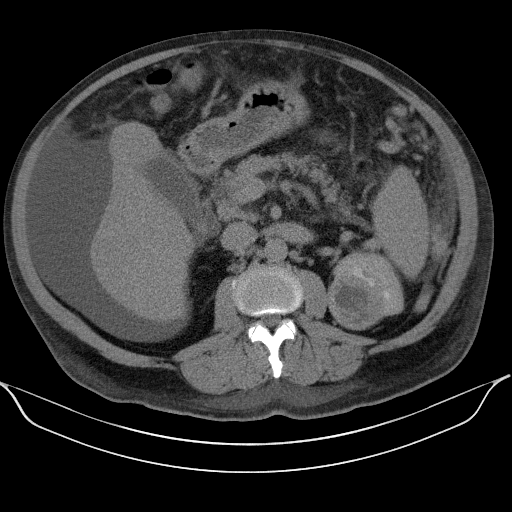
Picture 1: Contrast-enhanced CT (delayed phase), axial slice, soft-tissue window (W 360, L 60).
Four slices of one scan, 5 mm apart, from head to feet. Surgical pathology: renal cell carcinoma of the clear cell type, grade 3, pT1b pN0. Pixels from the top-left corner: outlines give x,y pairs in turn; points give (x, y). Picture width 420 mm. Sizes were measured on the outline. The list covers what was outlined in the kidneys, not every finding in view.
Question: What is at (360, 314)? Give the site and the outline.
Answer: Left renal mass, 51 × 44 mm; outline (352,273,362,277,381,292,384,302,381,316,375,324,365,329,354,330,336,323,328,307,327,291,329,284,343,274).
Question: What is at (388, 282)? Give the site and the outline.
Answer: Left kidney; outline (354,251,375,252,384,256,399,276,403,292,403,309,398,314,380,319,385,300,378,287,351,272,334,279,333,269,336,263).
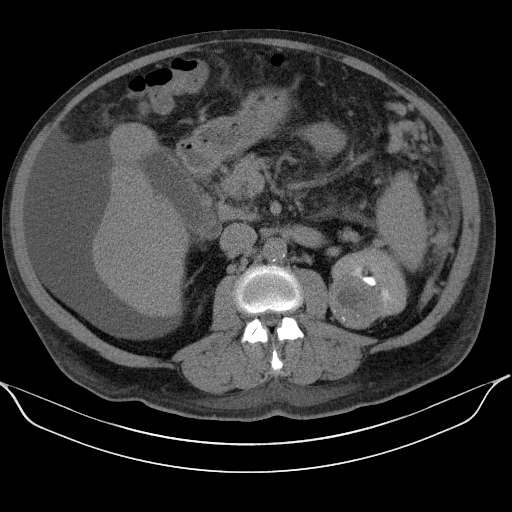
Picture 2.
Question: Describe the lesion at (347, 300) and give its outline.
Answer: Left renal mass, 48 × 40 mm; outline (346,274,355,275,378,289,382,307,378,317,365,328,356,329,341,325,333,316,329,306,329,285).
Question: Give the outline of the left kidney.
Answer: Outline (368,247,387,251,405,276,408,294,404,309,398,314,378,318,383,306,378,289,352,273,333,281,331,268,335,261,349,252).
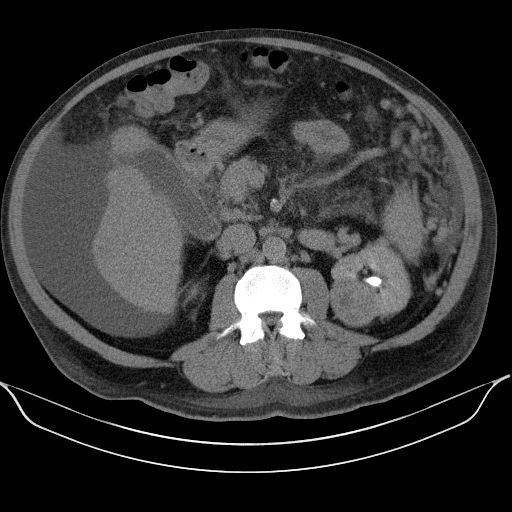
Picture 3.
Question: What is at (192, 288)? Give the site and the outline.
Answer: Right kidney, 23 × 13 mm; outline (202,281,203,288,202,293,198,295,196,298,186,303,184,302,188,283).
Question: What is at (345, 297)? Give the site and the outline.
Answer: Left renal mass, 45 × 39 mm; outline (346,277,356,279,375,290,378,297,378,312,368,325,348,326,335,317,330,292,336,280).
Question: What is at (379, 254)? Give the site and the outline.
Answer: Left kidney; outline (374,240,385,242,399,253,410,278,411,294,407,304,399,312,385,317,376,316,379,312,379,297,373,288,356,278,346,277,334,282,331,274,331,269,338,259,360,250).
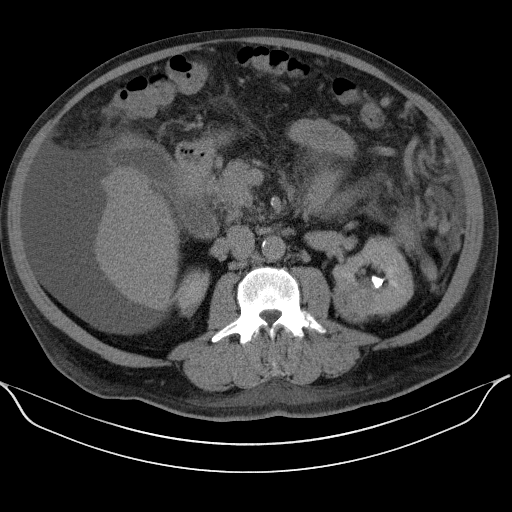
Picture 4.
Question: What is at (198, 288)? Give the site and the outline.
Answer: Right kidney, 43 × 24 mm; outline (192,267,207,270,209,274,209,282,203,300,193,314,187,316,180,314,174,301,174,295,183,274).
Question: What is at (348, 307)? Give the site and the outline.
Answer: Left renal mass, 40 mm in long axis; outline (346,281,353,282,369,288,373,292,375,298,371,316,366,321,360,323,350,323,336,314,332,297,336,283).
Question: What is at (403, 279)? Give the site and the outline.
Answer: Left kidney; outline (376,235,389,237,395,241,410,268,413,282,413,293,407,303,398,311,386,315,372,315,376,298,370,288,345,280,336,283,335,285,332,274,338,260,344,256,356,253,368,237).